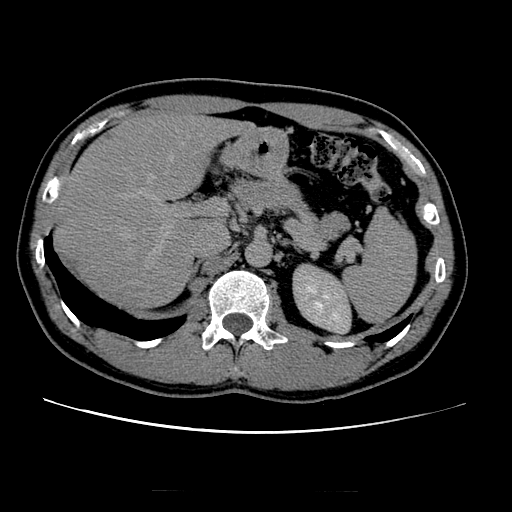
Picture 1: Delayed-phase CT, axial slice, soft-tissue window (W 300, L 70).
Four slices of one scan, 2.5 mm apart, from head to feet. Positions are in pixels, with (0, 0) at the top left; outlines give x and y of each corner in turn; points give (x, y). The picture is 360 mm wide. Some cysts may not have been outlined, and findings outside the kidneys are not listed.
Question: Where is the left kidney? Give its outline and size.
Answer: <outline>306 262 314 264 339 279 346 292 351 311 348 332 341 334 327 331 302 316 294 302 292 291 292 275 299 264</outline>, 5.9 cm in long axis.
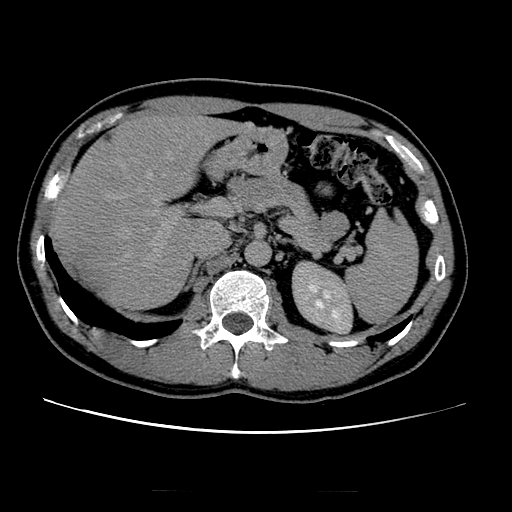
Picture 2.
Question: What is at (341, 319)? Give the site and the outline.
Answer: Left kidney, 6.1 × 3.7 cm; <outline>299 261 313 261 341 279 352 309 349 332 340 334 324 330 301 316 295 305 291 286 293 270</outline>.
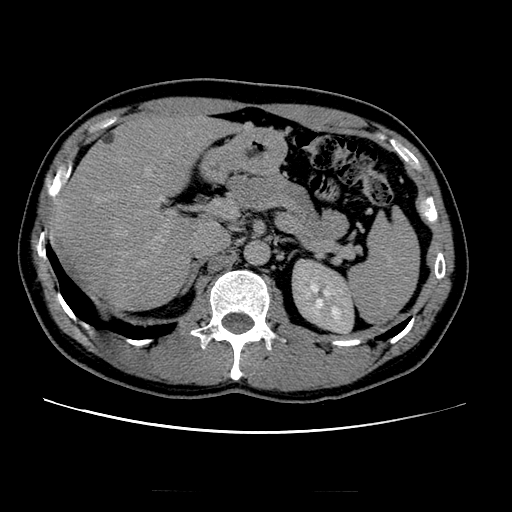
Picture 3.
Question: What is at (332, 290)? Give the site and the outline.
Answer: Left kidney, 6.3 cm in long axis; <outline>302 258 313 259 345 278 354 312 352 329 348 333 322 329 301 315 294 303 291 287 295 261</outline>.
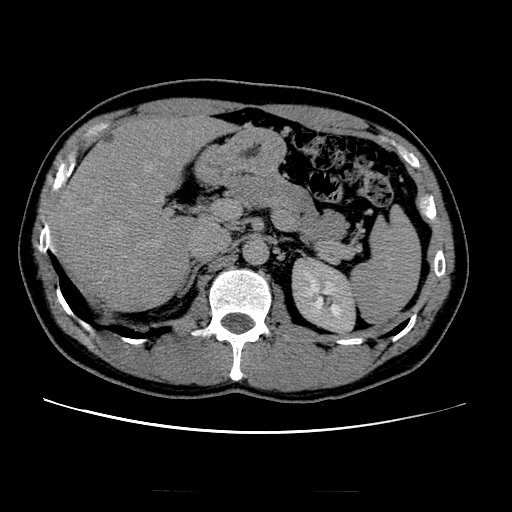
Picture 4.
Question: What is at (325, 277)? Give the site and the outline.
Answer: Left kidney, 6.4 × 4.2 cm; <outline>313 257 346 276 355 309 354 324 351 331 338 333 326 330 307 321 295 305 291 287 292 269 296 259</outline>.